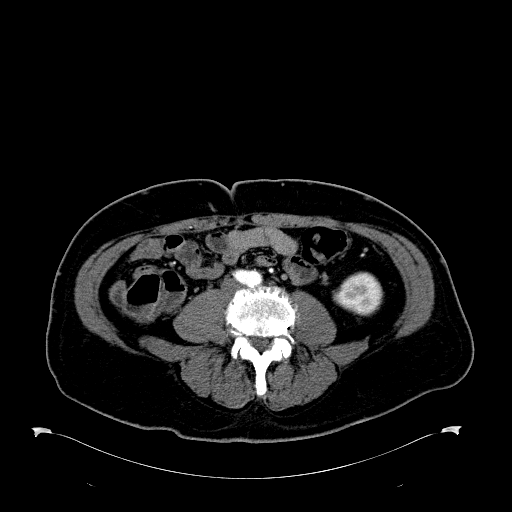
Picture 1: Arterial-phase CT, axial slice, soft-tissue window (W 300, L 70).
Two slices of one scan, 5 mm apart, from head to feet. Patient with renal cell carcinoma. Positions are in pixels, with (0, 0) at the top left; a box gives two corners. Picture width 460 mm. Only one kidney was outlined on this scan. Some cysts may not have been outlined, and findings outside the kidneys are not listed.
Left kidney: 47 mm in long axis; box x1=332 y1=271 x2=383 y2=315.
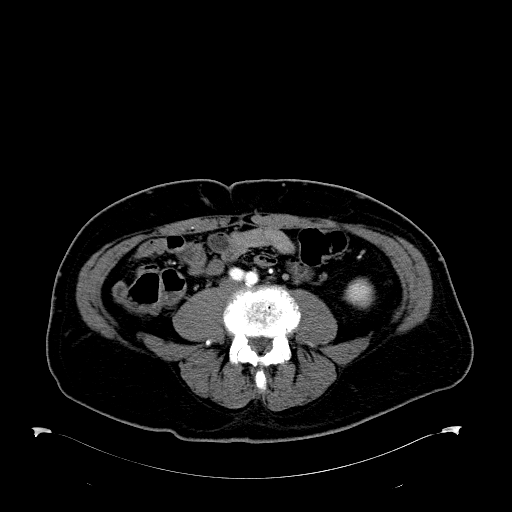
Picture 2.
The picture shows the left kidney, 29 × 28 mm; box x1=343 y1=277 x2=374 y2=309.